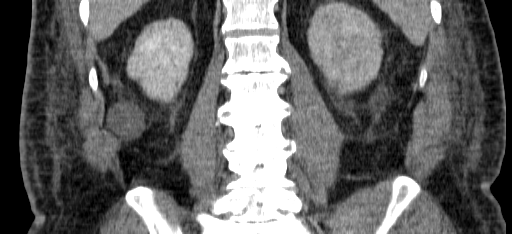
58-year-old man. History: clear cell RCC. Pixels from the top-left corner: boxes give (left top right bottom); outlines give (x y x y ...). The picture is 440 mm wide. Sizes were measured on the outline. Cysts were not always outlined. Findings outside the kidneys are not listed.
| Finding | Details | Position |
|---|---|---|
| Right renal cyst | 36 × 32 mm | outline (121 100 132 101 137 105 143 115 145 126 140 135 128 140 121 140 118 136 107 126 107 115 109 109 114 103) |
| Right kidney | 74 × 54 mm | outline (172 17 180 19 188 28 194 51 180 90 172 102 162 102 148 97 138 82 128 76 127 60 144 26) |
| Outer part of the cyst in the left kidney | 12 mm in long axis | box (327 82 339 93) |
| Left kidney | 83 mm in long axis | outline (327 0 347 2 366 12 382 34 380 45 382 55 376 77 360 90 340 95 338 93 340 88 337 82 327 84 324 74 314 62 306 33 314 9) |
Contrast-enhanced CT, coronal reformat, soft-tissue window (W 360, L 60).